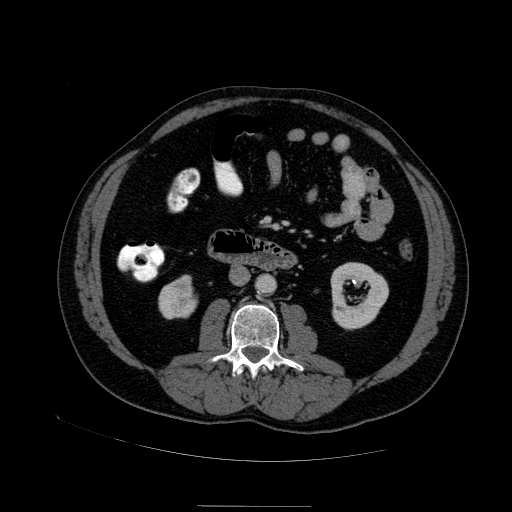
Picture 1: Contrast-enhanced CT, axial slice, soft-tissue window (W 450, L 110).
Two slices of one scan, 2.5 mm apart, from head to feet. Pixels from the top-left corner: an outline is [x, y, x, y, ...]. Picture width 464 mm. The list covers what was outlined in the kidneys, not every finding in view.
[{"finding": "right kidney", "details": "4.5 × 3.6 cm", "outline": "[189, 275, 191, 277, 195, 293, 198, 298, 198, 303, 194, 311, 187, 318, 166, 319, 158, 308, 158, 297, 162, 287, 180, 276]"}, {"finding": "left kidney", "details": "6.3 cm in long axis", "outline": "[346, 262, 360, 262, 371, 267, 386, 280, 389, 290, 375, 319, 360, 328, 341, 327, 334, 321, 331, 312, 330, 278, 334, 268]"}]
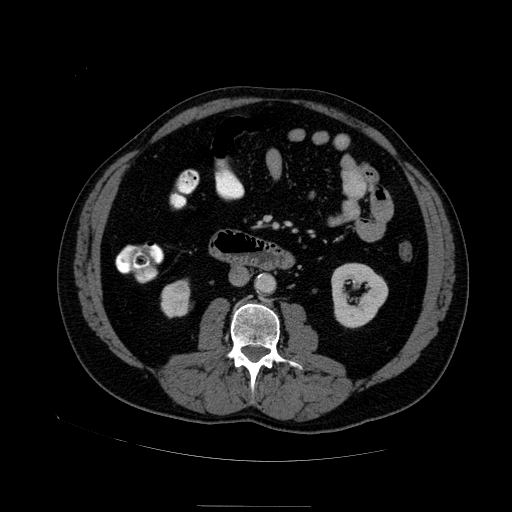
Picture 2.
[{"finding": "right kidney", "details": "4.0 × 3.1 cm", "outline": "[187, 278, 189, 282, 189, 300, 192, 303, 192, 307, 187, 314, 169, 318, 161, 310, 161, 291, 165, 286, 175, 281]"}, {"finding": "left kidney", "details": "6.1 × 5.4 cm", "outline": "[349, 262, 370, 267, 383, 278, 388, 289, 386, 299, 375, 316, 356, 328, 346, 328, 335, 319, 331, 276, 334, 270]"}]